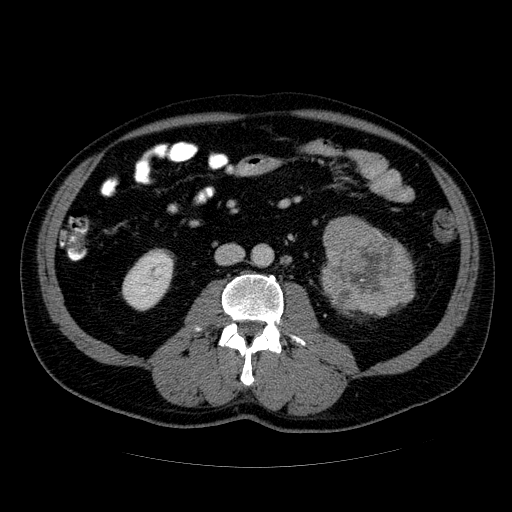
Venous-phase CT, axial slice, soft-tissue window (W 400, L 90).
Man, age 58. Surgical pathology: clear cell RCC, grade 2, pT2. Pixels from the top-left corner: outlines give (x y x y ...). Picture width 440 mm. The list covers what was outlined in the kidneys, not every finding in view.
| Finding | Details | Position |
|---|---|---|
| Right kidney | 58 mm in long axis, averaging 160 HU | outline (160 249 167 251 173 259 172 275 167 291 153 307 144 311 134 309 127 304 121 292 127 272 148 251) |
| Mass in the left kidney | 98 × 79 mm, mean 80 HU | outline (349 215 357 216 396 239 408 251 414 264 414 296 407 305 380 317 360 311 340 311 332 306 323 293 320 276 322 266 326 262 326 249 323 243 324 230 329 221 334 218) |